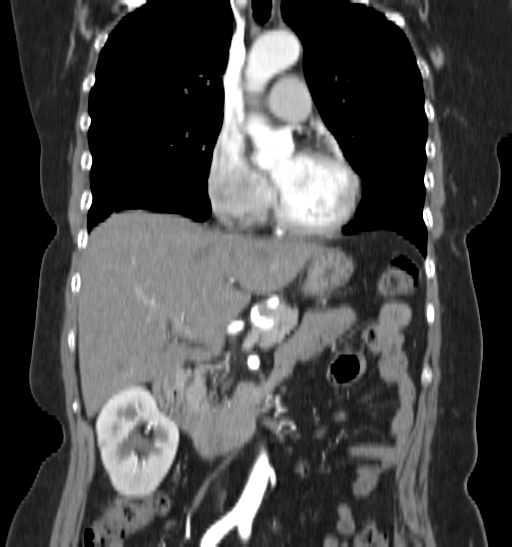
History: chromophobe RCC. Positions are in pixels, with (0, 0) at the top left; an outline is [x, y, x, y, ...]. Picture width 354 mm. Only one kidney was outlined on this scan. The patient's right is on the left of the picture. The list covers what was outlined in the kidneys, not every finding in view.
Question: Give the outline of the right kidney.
Answer: Outline [129, 386, 146, 387, 158, 407, 175, 422, 179, 435, 176, 454, 163, 480, 153, 493, 141, 498, 126, 498, 115, 491, 102, 463, 94, 428, 96, 417, 106, 400], 79 × 59 mm.
Coronal reformat of a contrast-enhanced CT (arterial phase), soft-tissue window (W 400, L 40).